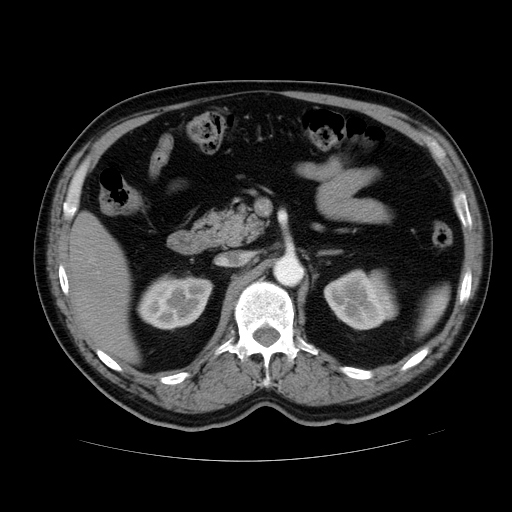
Contrast-enhanced CT, axial slice, soft-tissue window (W 350, L 50).
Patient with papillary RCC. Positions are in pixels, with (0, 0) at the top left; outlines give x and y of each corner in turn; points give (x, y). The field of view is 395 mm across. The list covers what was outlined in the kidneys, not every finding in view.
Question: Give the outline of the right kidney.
Answer: <outline>164 275 177 278 191 276 211 282 212 288 204 309 192 323 167 330 159 329 140 318 137 310 138 303 144 292</outline>, 62 × 43 mm.
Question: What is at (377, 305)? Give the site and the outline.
Answer: Left kidney, 60 mm in long axis; <outline>360 269 367 274 372 270 380 270 385 274 394 296 397 314 378 326 366 330 354 329 335 316 324 290 332 281 353 270</outline>.